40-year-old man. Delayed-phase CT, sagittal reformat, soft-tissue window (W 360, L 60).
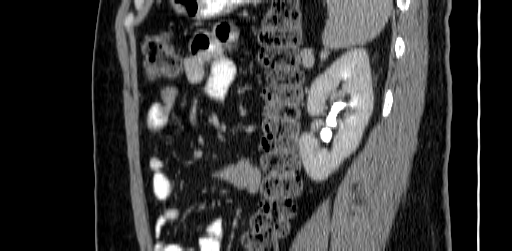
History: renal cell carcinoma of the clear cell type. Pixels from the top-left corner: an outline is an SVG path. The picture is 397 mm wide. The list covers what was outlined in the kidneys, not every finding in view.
- Left kidney: 110 × 52 mm; outline M352 48H363L369 58L373 104L369 121L358 147L326 179L318 182L308 176L299 152V139L313 128L314 120L307 108L308 91L312 80L343 52Z